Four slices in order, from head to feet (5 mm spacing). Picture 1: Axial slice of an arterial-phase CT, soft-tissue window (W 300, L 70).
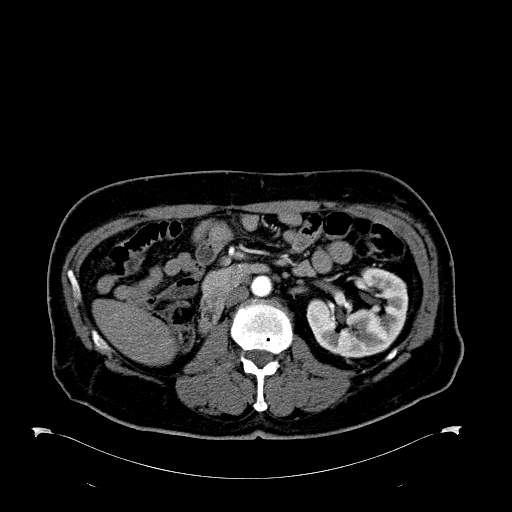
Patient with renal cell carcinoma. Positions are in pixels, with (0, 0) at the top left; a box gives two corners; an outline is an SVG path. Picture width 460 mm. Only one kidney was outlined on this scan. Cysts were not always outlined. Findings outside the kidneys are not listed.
FINDINGS: The left kidney is seen (96 × 65 mm); outline M376 268L400 277L406 285V315L401 331L385 350L366 356H343L328 351L316 341L306 317V309L311 299L318 298L334 303L336 298L343 296L351 301L352 312L369 309L371 304L360 294L369 293L357 286L361 270Z.
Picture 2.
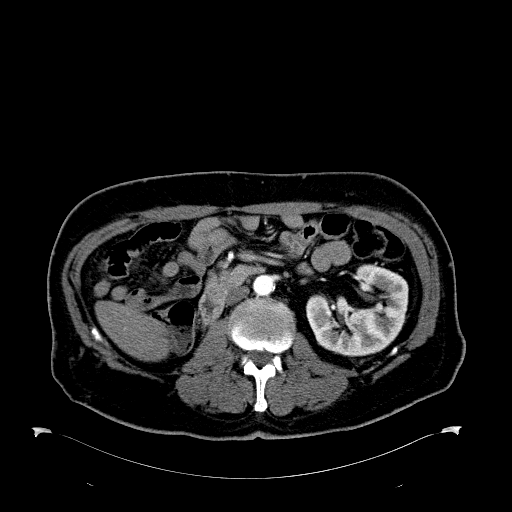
FINDINGS: Left kidney: 98 mm in long axis; outline M359 266H378L401 276L407 286L405 317L401 330L384 348L366 355L348 356L326 349L316 341L306 317V304L310 296L320 294L335 301L337 296H342L356 307L369 308L377 301L366 300L358 292L359 283L354 276Z.
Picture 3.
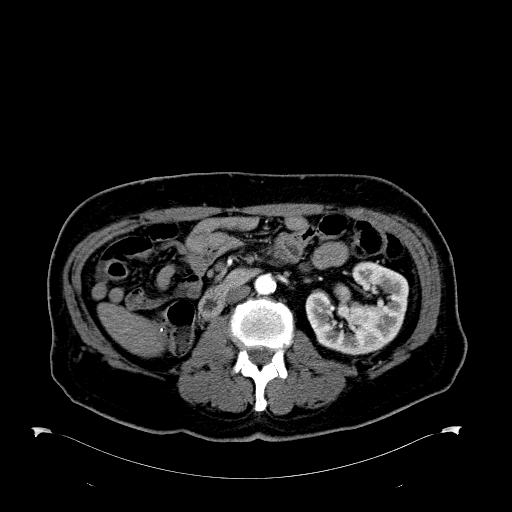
FINDINGS: The picture shows the left kidney, 97 × 70 mm; outline M372 262L404 276L408 286L406 310L396 335L381 348L361 354H350L321 345L317 340L306 315L307 296L314 291H324L333 304L337 305L339 301L333 289L337 283H340L351 292L352 301L363 305H375L380 297L386 304L387 295L381 290L372 294L371 297H366L359 289L361 286L352 276V270L357 264Z.
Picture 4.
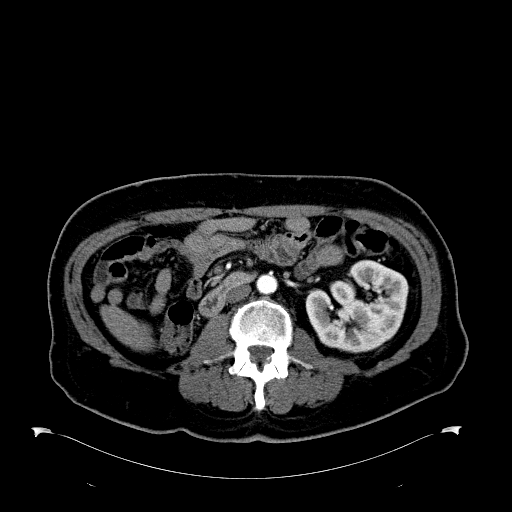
FINDINGS:
1. Left kidney (part 1 of 2): 95 × 72 mm; outline M365 260L375 261L405 277L407 285L406 304L400 325L389 339L375 348L356 352L327 346L320 341L306 311V297L311 291L317 289L325 291L336 310L341 306L332 297L330 285L333 281L349 279L356 288L357 298L368 303L377 297L375 291L365 290L347 275L354 263Z.
2. Left kidney (part 2 of 2): 5 × 4 mm; box x1=367 y1=292 x2=371 y2=296.